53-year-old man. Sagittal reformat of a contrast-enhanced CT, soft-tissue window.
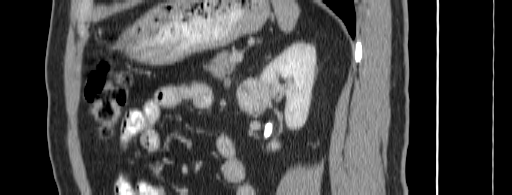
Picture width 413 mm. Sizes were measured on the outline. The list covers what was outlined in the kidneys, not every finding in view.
Tumor in the left kidney: 33 × 32 mm. The left kidney (part 1 of 2) is seen (13 × 10 mm). The left kidney (part 2 of 2) is seen (77 × 44 mm).
The tumor in the left kidney proved to be clear cell RCC.